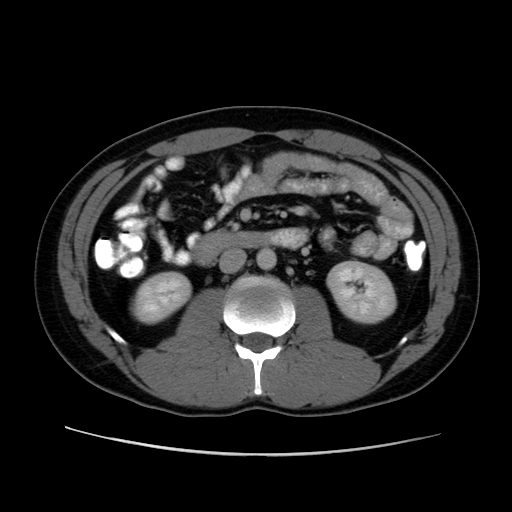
Contrast-enhanced CT, axial slice, soft-tissue window.
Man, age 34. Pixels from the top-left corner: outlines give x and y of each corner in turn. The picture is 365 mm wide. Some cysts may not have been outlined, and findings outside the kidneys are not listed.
| Finding | Details | Position |
|---|---|---|
| Right kidney | 4.9 × 3.2 cm | <outline>161 271 181 272 191 287 191 295 184 306 155 324 139 322 130 315 131 298 145 278</outline> |
| Left kidney | 5.5 × 4.3 cm | <outline>347 260 357 260 382 269 395 291 397 306 392 315 373 324 357 323 346 318 326 285 331 266</outline> |